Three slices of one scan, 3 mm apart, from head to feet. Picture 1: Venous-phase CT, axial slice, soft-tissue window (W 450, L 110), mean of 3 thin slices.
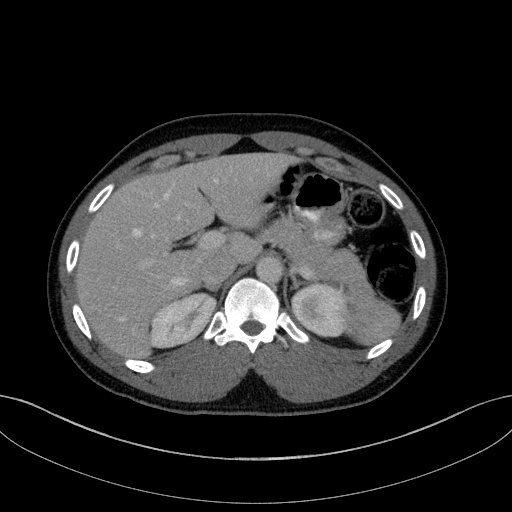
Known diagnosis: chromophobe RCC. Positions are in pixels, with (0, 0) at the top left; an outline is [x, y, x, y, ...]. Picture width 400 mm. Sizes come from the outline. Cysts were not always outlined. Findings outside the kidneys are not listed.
The picture shows the right kidney, 60 mm in long axis, averaging 175 HU; outline [204, 293, 215, 299, 215, 307, 208, 322, 194, 338, 173, 347, 156, 347, 152, 345, 152, 323, 160, 309, 173, 301, 194, 294]. The left kidney is seen (49 mm in long axis, mean 170 HU); outline [316, 283, 341, 289, 346, 301, 342, 314, 345, 321, 344, 333, 338, 336, 322, 336, 302, 326, 293, 312, 291, 302, 297, 291].
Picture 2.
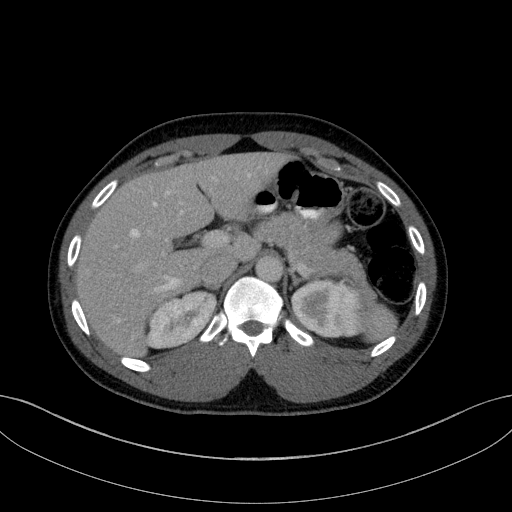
The right kidney is seen (64 × 36 mm, averaging 170 HU); outline [204, 291, 214, 296, 216, 301, 214, 310, 196, 336, 174, 347, 158, 348, 149, 345, 150, 321, 158, 306, 193, 292]. The picture shows the left kidney, 59 × 45 mm, averaging 160 HU; outline [317, 280, 330, 280, 347, 285, 355, 294, 357, 301, 358, 332, 350, 336, 324, 337, 307, 329, 293, 311, 291, 299, 293, 293, 301, 286].
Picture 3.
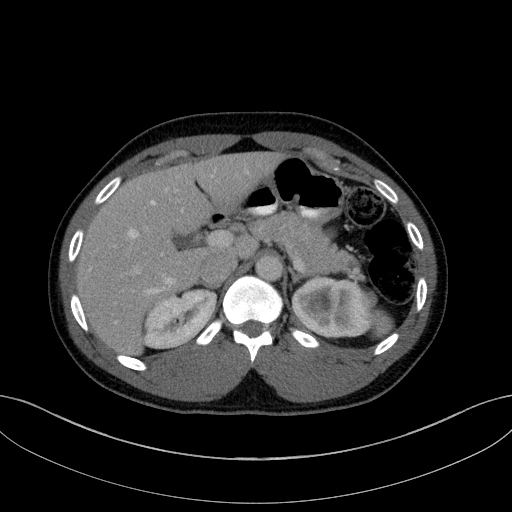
Right kidney: 68 × 39 mm, about 170 HU; outline [198, 289, 216, 295, 213, 313, 195, 337, 175, 347, 157, 348, 146, 345, 145, 323, 157, 302]. The left kidney is seen (65 × 49 mm); outline [319, 277, 356, 282, 368, 305, 368, 328, 357, 336, 322, 336, 301, 323, 292, 306, 293, 294, 306, 280].